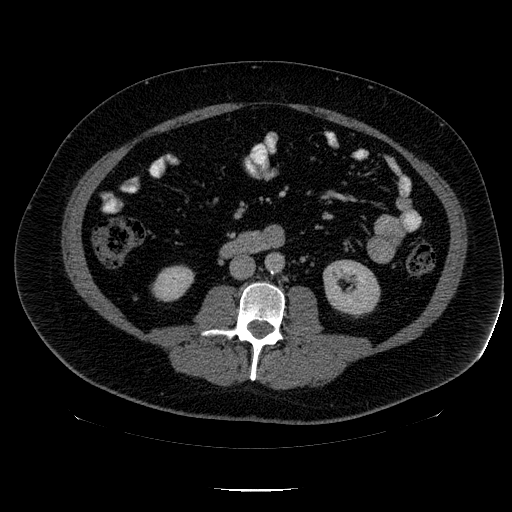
Axial slice of a contrast-enhanced CT, soft-tissue window (W 450, L 110).
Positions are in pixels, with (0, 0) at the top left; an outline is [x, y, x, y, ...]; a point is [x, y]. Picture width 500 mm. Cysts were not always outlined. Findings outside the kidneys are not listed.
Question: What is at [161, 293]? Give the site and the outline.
Answer: Right kidney, 46 mm in long axis, averaging 135 HU; outline [183, 265, 193, 271, 194, 275, 193, 282, 178, 299, 166, 302, 158, 300, 152, 295, 150, 285, 164, 267].
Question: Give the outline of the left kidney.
Answer: Outline [337, 260, 354, 260, 367, 267, 375, 276, 380, 290, 379, 301, 374, 309, 354, 316, 333, 309, 323, 286, 323, 269], 63 mm in long axis, about 130 HU.